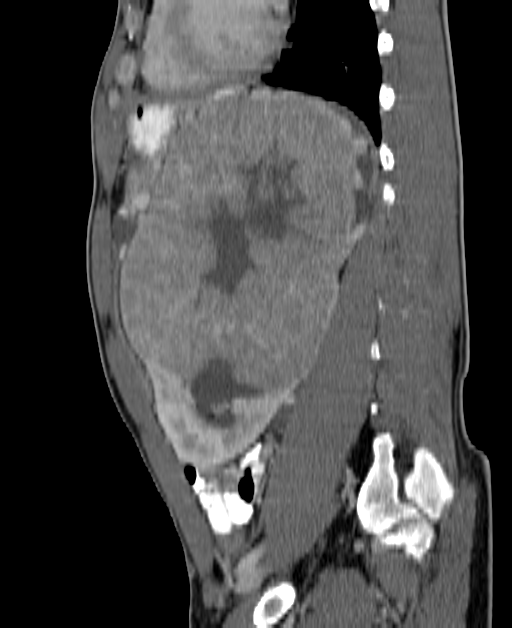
Contrast-enhanced CT, sagittal reformat, soft-tissue window.
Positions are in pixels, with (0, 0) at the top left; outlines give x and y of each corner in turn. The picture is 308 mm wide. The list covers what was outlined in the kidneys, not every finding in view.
The picture shows the left kidney, <outline>165 374 171 379 183 380 192 397 203 408 211 404 229 403 253 390 262 394 276 389 292 391 248 447 226 463 212 468 198 468 179 461 157 417 151 376</outline>. The picture shows the region outlined for the tumor in the left kidney, <outline>261 85 267 85 274 90 298 90 306 95 317 95 338 106 362 135 365 146 365 152 358 161 364 186 357 195 354 243 339 270 338 298 316 362 297 387 275 388 267 393 254 389 229 402 210 403 203 407 192 397 183 380 149 372 127 337 120 307 121 265 126 245 134 232 137 221 152 203 161 170 182 121 192 118 203 101 221 100 229 95 245 95</outline>.
The tumor in the left kidney proved to be chromophobe renal cell carcinoma.